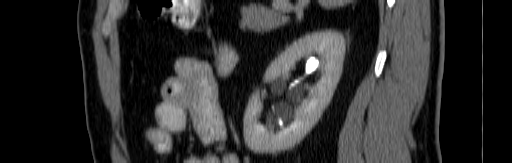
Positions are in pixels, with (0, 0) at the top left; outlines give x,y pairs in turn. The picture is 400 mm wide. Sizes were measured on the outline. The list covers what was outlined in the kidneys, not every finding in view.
- Left kidney: outline (333,29,343,32,347,49,342,73,332,98,317,123,291,149,274,155,270,152,252,152,244,140,243,119,253,90,260,86,265,89,259,119,262,124,266,123,272,106,288,100,287,90,275,95,270,83,262,81,268,64,278,52,307,32)
Sagittal reformat of a delayed-phase CT, soft-tissue window.